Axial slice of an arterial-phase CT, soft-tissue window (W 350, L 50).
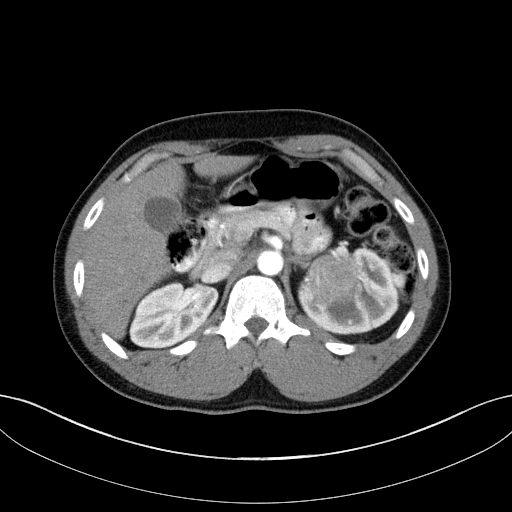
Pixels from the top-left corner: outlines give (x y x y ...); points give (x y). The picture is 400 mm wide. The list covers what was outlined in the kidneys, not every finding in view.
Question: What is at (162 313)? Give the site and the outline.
Answer: Right kidney, 78 mm in long axis; outline (177 282 184 288 199 283 216 288 218 298 204 323 184 339 167 347 141 347 133 343 130 328 136 307 154 290).
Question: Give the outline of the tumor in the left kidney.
Answer: Outline (325 252 348 253 357 266 360 287 353 300 327 306 314 299 306 275 314 258), 46 mm in long axis.
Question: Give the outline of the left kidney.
Answer: Outline (358 248 370 249 388 261 396 277 398 303 395 313 386 323 371 330 352 334 333 333 315 323 302 310 298 297 303 276 306 277 307 286 317 302 327 307 348 302 354 299 360 287 358 266 347 252).
Tissue diagnosis of the tumor in the left kidney: chromophobe renal cell carcinoma.